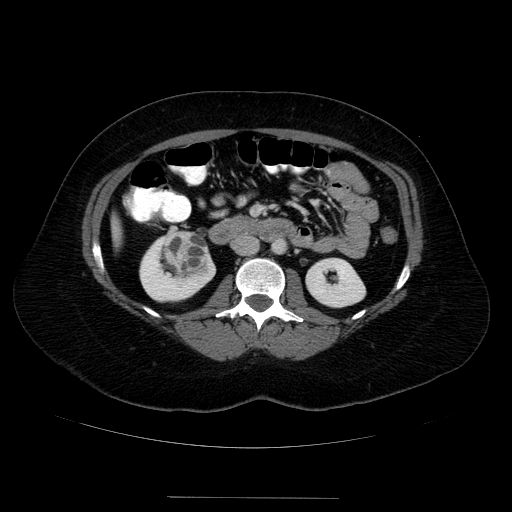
Picture 1: Contrast-enhanced CT, axial slice, soft-tissue window (W 450, L 110).
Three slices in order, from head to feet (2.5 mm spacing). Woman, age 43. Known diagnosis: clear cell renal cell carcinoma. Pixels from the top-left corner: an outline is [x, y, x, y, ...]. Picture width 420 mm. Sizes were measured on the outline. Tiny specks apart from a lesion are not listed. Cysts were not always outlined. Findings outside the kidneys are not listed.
Right kidney: mean 210 HU; outline [168, 233, 168, 237, 161, 246, 161, 258, 169, 266, 190, 278, 208, 269, 209, 254, 216, 270, 211, 280, 197, 293, 174, 303, 158, 302, 145, 292, 139, 276, 140, 263, 145, 251, 157, 238]. Region outlined for the mass in the lower pole of the right kidney: outline [178, 231, 194, 232, 203, 236, 208, 252, 208, 268, 206, 271, 187, 277, 183, 273, 177, 272, 163, 261, 162, 246, 164, 240, 169, 237, 169, 232]. The picture shows the left kidney, 5.3 cm in long axis, averaging 215 HU; outline [326, 258, 345, 260, 359, 276, 366, 294, 355, 304, 332, 307, 321, 304, 306, 288, 307, 271, 315, 262].
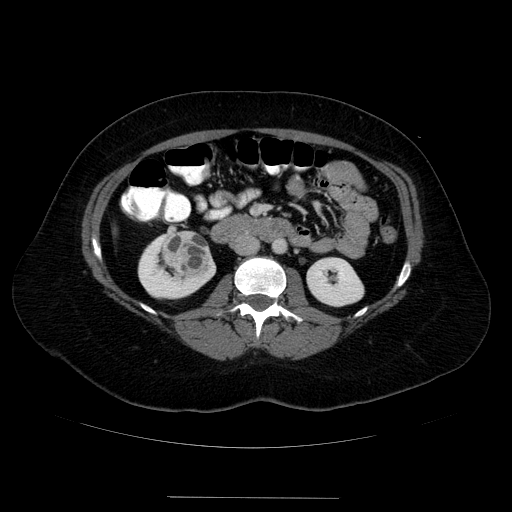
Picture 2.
Right kidney: about 215 HU; outline [167, 232, 168, 236, 159, 249, 162, 264, 171, 274, 192, 278, 201, 273, 209, 259, 209, 251, 216, 271, 208, 282, 193, 293, 175, 299, 158, 299, 146, 292, 139, 281, 137, 268, 145, 246]. Region outlined for the mass in the lower pole of the right kidney: outline [192, 231, 207, 241, 208, 259, 201, 273, 192, 277, 175, 275, 162, 263, 160, 249, 170, 232]. Left kidney: 5.1 × 4.0 cm, about 210 HU; outline [322, 258, 341, 258, 353, 267, 363, 284, 364, 293, 361, 299, 351, 304, 340, 306, 325, 304, 318, 301, 308, 288, 307, 270, 313, 262].
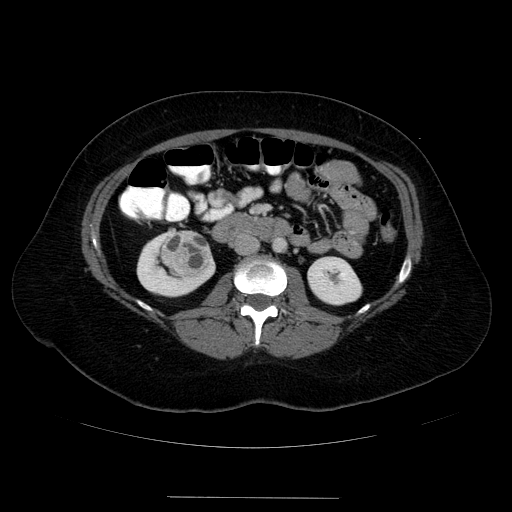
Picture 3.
The picture shows the right kidney, mean 210 HU; outline [168, 230, 177, 231, 166, 238, 160, 258, 171, 272, 182, 278, 198, 275, 204, 271, 210, 262, 211, 254, 215, 264, 215, 271, 205, 282, 189, 293, 174, 297, 149, 292, 139, 282, 136, 272, 139, 255, 145, 244]. The region outlined for the mass in the lower pole of the right kidney is seen; outline [182, 230, 191, 230, 203, 236, 208, 243, 210, 261, 204, 271, 190, 277, 181, 277, 172, 272, 161, 259, 161, 251, 166, 238]. The left kidney is seen (4.9 × 3.9 cm, about 215 HU); outline [327, 256, 338, 257, 346, 261, 361, 284, 362, 291, 359, 298, 345, 304, 327, 304, 319, 299, 311, 291, 307, 280, 307, 271, 311, 263].